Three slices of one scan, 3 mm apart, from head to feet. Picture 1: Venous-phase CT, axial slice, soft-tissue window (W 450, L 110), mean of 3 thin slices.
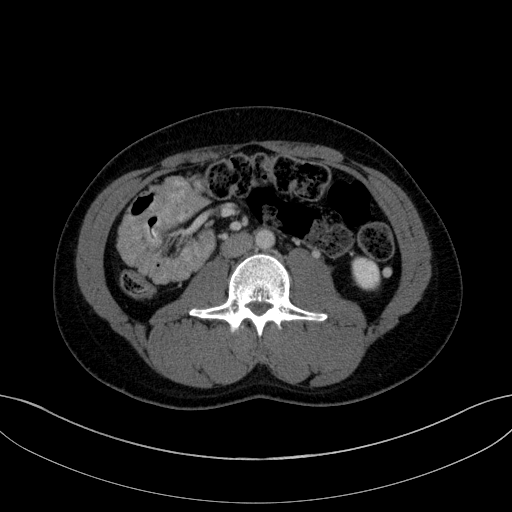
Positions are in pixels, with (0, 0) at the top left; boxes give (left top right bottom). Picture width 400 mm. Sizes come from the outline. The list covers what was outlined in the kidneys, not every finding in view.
The picture shows the left kidney, 3.2 × 2.3 cm, mean 170 HU; box (350 256 381 291).
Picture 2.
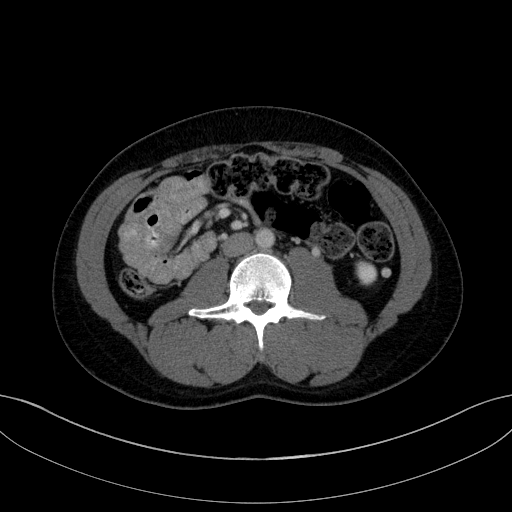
The left kidney is seen (2.2 × 1.6 cm, averaging 150 HU); box (355 260 377 286).
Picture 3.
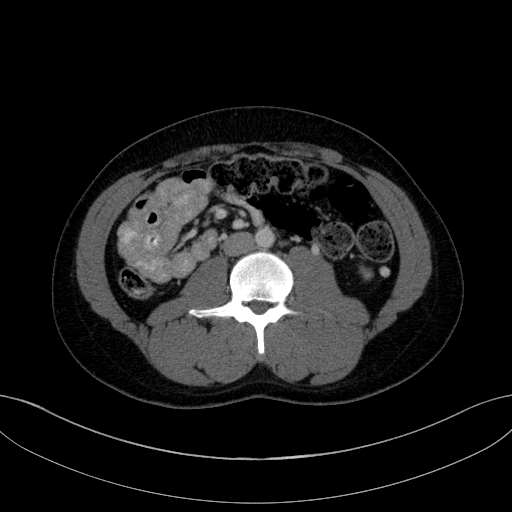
The left kidney is seen (1.4 cm in long axis, mean 50 HU); box (359 265 372 280).